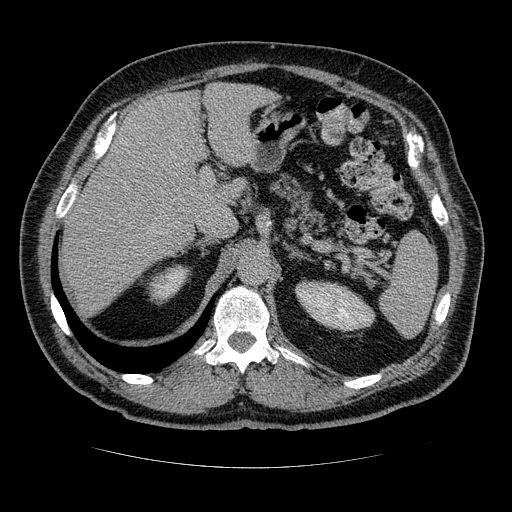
Axial slice of a contrast-enhanced CT (delayed phase), soft-tissue window.
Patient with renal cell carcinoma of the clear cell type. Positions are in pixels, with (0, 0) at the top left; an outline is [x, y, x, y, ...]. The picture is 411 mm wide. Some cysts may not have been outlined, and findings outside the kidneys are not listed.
| Finding | Details | Position |
|---|---|---|
| Right kidney | 42 mm in long axis | outline [173, 264, 181, 264, 190, 268, 190, 273, 187, 281, 172, 297, 160, 304, 150, 301, 147, 283, 150, 276, 162, 272, 165, 268] |
| Left kidney | 70 × 37 mm | outline [305, 279, 327, 281, 346, 286, 361, 296, 363, 301, 372, 307, 375, 320, 370, 326, 344, 332, 326, 327, 309, 316, 298, 301, 294, 288, 296, 283] |